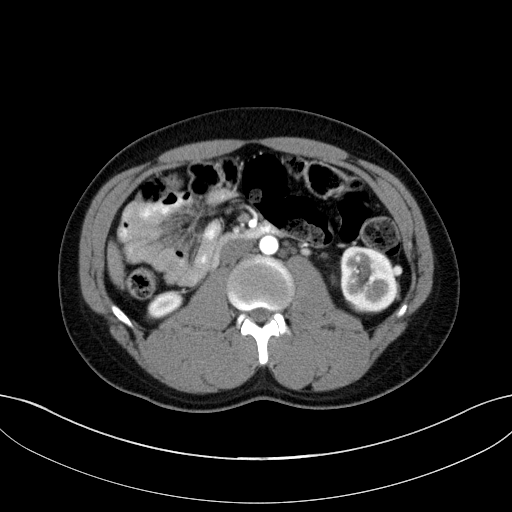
Picture 1: Axial slice of an arterial-phase CT, soft-tissue window (W 350, L 50).
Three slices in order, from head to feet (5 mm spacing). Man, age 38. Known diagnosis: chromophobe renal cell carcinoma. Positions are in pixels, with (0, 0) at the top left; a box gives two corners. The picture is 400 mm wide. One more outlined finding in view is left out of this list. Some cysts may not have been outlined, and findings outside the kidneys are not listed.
| Finding | Details | Position |
|---|---|---|
| Right kidney | 3.1 × 1.8 cm | box x1=148 y1=291 x2=182 y2=318 |
| Left kidney | 5.6 cm in long axis | box x1=340 y1=246 x2=397 y2=312 |
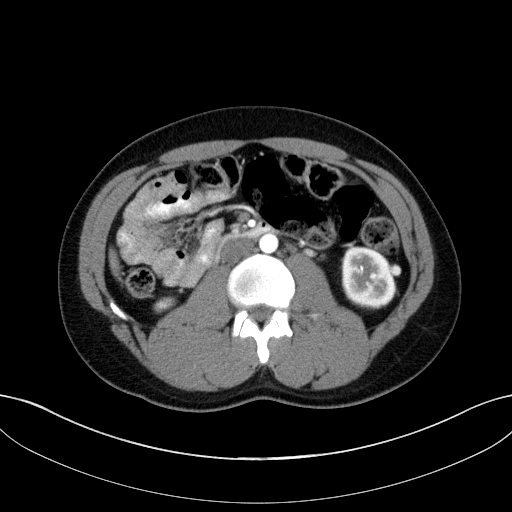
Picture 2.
| Finding | Details | Position |
|---|---|---|
| Right kidney | 1.9 × 1.1 cm | box x1=153 y1=296 x2=176 y2=313 |
| Left kidney | 5.3 × 4.3 cm | box x1=341 y1=246 x2=396 y2=308 |
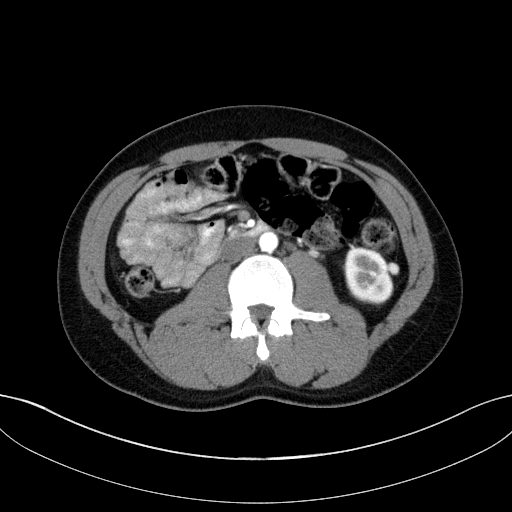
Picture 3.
- Left kidney: 5.0 cm in long axis; box x1=344 y1=247 x2=393 y2=304